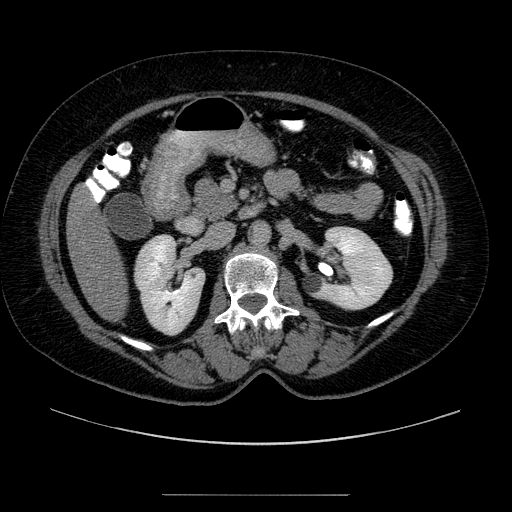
Picture 1: Contrast-enhanced CT (delayed phase), axial slice, soft-tissue window.
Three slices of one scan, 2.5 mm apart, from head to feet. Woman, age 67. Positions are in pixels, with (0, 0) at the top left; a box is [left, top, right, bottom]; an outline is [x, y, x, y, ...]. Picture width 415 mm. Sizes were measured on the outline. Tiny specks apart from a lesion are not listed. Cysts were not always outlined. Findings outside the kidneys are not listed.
| Finding | Details | Position |
|---|---|---|
| Right kidney | 83 × 59 mm | outline [160, 234, 173, 236, 178, 243, 177, 254, 181, 249, 185, 249, 191, 256, 192, 266, 201, 267, 205, 276, 195, 314, 186, 328, 174, 335, 155, 329, 148, 322, 143, 312, 140, 292, 133, 280, 133, 268, 138, 251, 145, 242] |
| Left renal cyst | 17 × 16 mm | outline [314, 273, 320, 275, 322, 283, 318, 291, 309, 293, 304, 289, 303, 279, 306, 275] |
| Left kidney | 72 × 68 mm | outline [345, 226, 363, 231, 377, 243, 392, 270, 390, 285, 375, 303, 352, 310, 309, 294, 319, 291, 323, 283, 316, 273, 319, 272, 317, 264, 320, 259, 317, 253, 329, 228] |
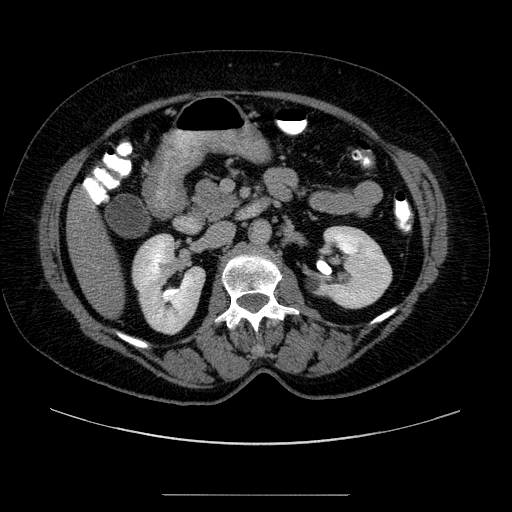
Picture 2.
| Finding | Details | Position |
|---|---|---|
| Right kidney | 83 × 60 mm | outline [160, 233, 172, 235, 179, 243, 176, 254, 180, 249, 186, 249, 191, 256, 192, 265, 202, 267, 205, 274, 193, 315, 183, 328, 173, 334, 157, 331, 147, 323, 131, 279, 132, 262, 143, 242] |
| Left renal cyst | 14 × 13 mm | outline [308, 277, 314, 277, 319, 279, 320, 282, 317, 290, 308, 291, 305, 287, 305, 279] |
| Left kidney | 71 mm in long axis | outline [348, 226, 359, 229, 379, 246, 390, 264, 392, 276, 388, 287, 374, 303, 359, 308, 346, 308, 312, 292, 317, 290, 321, 281, 308, 275, 318, 271, 318, 251, 324, 243, 324, 231, 328, 228] |
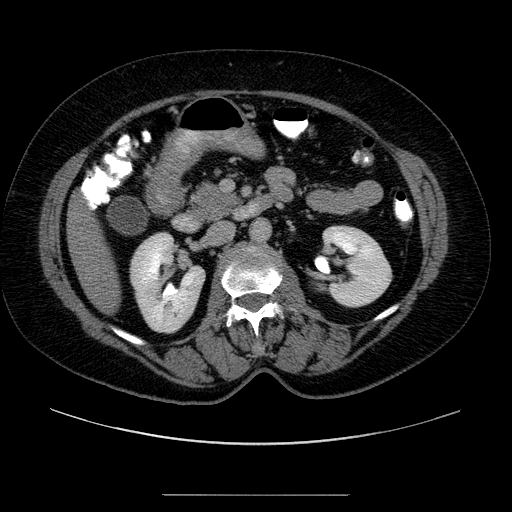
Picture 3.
| Finding | Details | Position |
|---|---|---|
| Right kidney | 84 mm in long axis | outline [161, 231, 170, 233, 179, 243, 180, 248, 187, 251, 193, 264, 204, 268, 205, 275, 191, 316, 179, 330, 171, 333, 158, 332, 147, 326, 136, 302, 129, 271, 131, 257, 137, 247, 148, 236] |
| Edge of the left renal cyst | 10 × 9 mm | box [309, 279, 319, 290] |
| Left kidney | 71 × 63 mm | outline [344, 225, 363, 230, 381, 248, 390, 265, 392, 277, 385, 291, 372, 303, 350, 307, 335, 302, 326, 292, 316, 291, 320, 282, 312, 273, 317, 270, 317, 256, 323, 246, 323, 231, 326, 228] |